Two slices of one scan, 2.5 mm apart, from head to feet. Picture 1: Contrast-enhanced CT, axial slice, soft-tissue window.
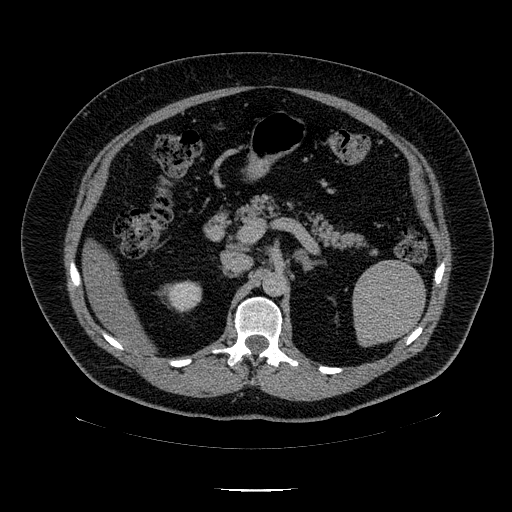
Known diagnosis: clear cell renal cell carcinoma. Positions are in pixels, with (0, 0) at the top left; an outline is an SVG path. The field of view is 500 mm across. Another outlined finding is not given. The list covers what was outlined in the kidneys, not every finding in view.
- Right kidney: 4.3 cm in long axis; outline M185 280L196 282L201 288V299L196 306L187 311L177 312L169 305L166 297L158 294V291L165 284Z
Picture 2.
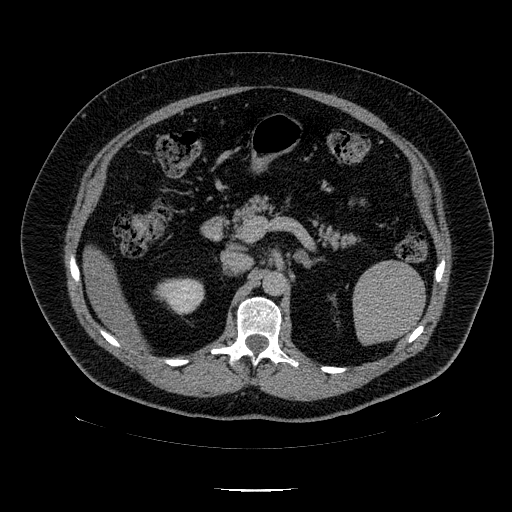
- Right kidney: 5.0 × 3.6 cm; outline M172 278L198 280L203 285V299L191 312L179 314L174 312L154 293V290L158 283Z